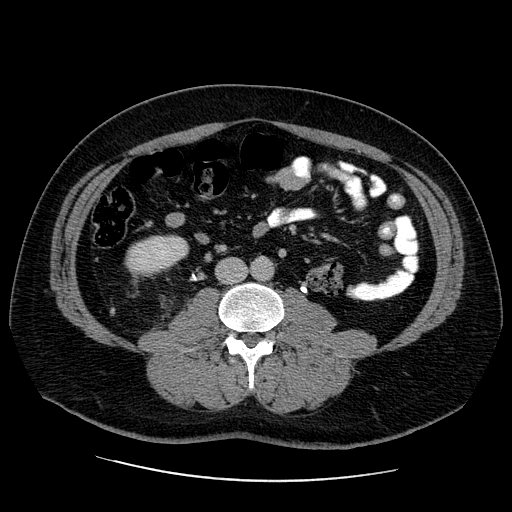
Axial slice of a contrast-enhanced CT (delayed phase), soft-tissue window (W 360, L 60).
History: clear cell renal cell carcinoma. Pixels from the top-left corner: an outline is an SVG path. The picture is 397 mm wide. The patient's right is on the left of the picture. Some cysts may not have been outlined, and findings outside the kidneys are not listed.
- Right kidney: 53 × 30 mm, averaging 120 HU; outline M174 234L186 240L189 247L187 256L157 274L133 277L124 264L126 252L131 245L151 235Z